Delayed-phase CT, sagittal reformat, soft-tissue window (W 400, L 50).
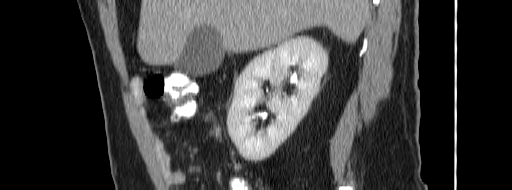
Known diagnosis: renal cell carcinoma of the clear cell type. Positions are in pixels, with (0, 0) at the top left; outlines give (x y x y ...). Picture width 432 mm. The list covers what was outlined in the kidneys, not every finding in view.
FINDINGS: Right kidney: 119 mm in long axis; outline (295 36 311 36 320 42 328 56 318 93 291 135 274 153 255 162 244 159 230 138 227 126 228 107 236 78 250 59).